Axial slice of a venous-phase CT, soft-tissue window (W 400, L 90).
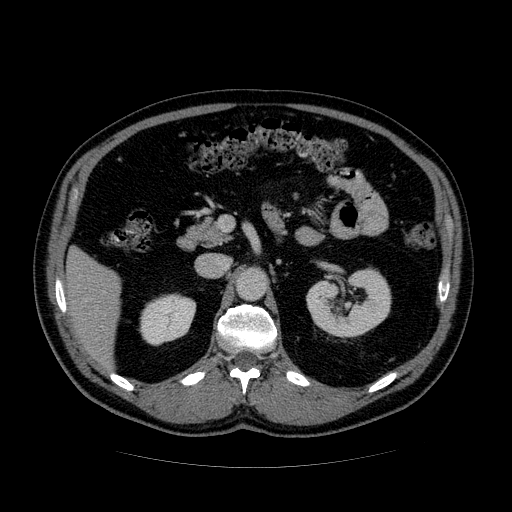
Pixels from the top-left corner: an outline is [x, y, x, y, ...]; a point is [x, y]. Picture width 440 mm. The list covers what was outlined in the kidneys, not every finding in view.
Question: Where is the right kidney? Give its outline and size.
Answer: Outline [171, 293, 179, 293, 193, 299, 195, 303, 195, 313, 186, 334, 156, 346, 142, 338, 139, 330, 141, 312, 149, 301], 5.6 × 4.0 cm.
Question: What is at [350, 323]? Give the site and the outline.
Answer: Left kidney, 7.4 cm in long axis; outline [369, 267, 379, 271, 386, 279, 391, 295, 389, 312, 387, 318, 372, 329, 355, 337, 344, 338, 331, 335, 314, 325, 306, 305, 306, 294, 312, 285, 324, 278, 325, 275, 342, 272, 342, 276, 346, 278, 354, 271].